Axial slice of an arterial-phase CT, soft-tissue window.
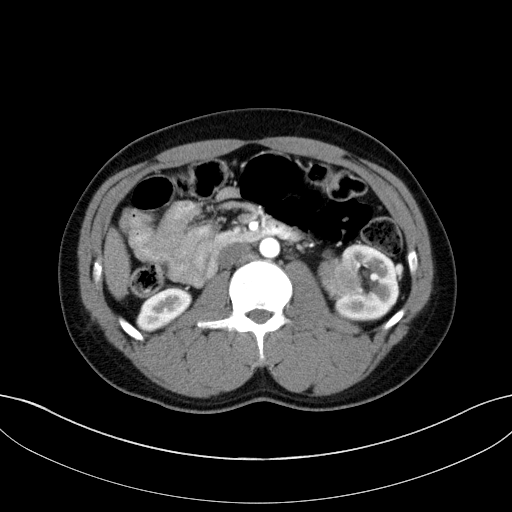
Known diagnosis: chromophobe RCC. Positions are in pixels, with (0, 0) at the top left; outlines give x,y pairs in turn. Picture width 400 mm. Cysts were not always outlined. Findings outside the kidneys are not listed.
FINDINGS:
1. The right kidney is seen (48 × 25 mm); outline (169,288,178,288,190,295,191,300,188,308,169,323,151,331,141,329,137,326,136,318,141,305,158,292).
2. Outer part of the tumor in the left kidney: 35 × 31 mm; outline (333,256,349,262,360,281,357,290,352,294,335,299,329,297,318,276,318,269,320,264).
3. Left kidney: 62 × 54 mm; outline (353,244,363,244,384,253,395,265,398,286,396,302,388,313,375,320,350,320,339,315,334,309,334,300,353,294,361,282,352,265,339,257).